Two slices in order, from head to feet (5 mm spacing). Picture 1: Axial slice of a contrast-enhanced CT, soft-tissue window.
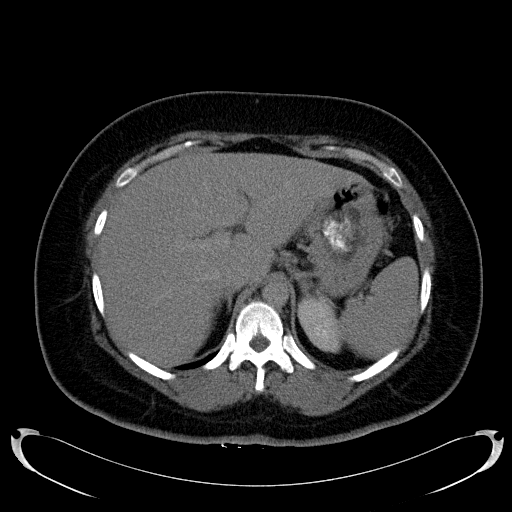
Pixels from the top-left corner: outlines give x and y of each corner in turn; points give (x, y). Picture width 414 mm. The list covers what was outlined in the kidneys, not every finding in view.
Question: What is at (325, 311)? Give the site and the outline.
Answer: Left kidney, 5.4 × 3.3 cm; <outline>325 296 335 304 342 341 338 352 322 351 307 338 297 315 297 306 301 297</outline>.
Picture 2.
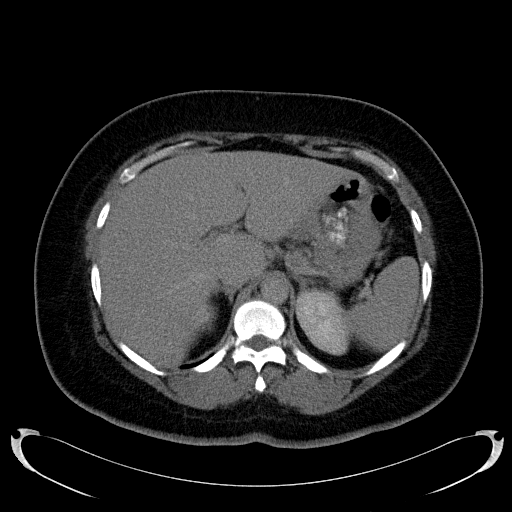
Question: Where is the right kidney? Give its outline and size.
Answer: <outline>207 305 209 310 214 314 213 319 206 325 199 326 198 325 197 314 201 308</outline>, 1.9 cm in long axis.
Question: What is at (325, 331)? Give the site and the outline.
Answer: Left kidney, 6.2 cm in long axis; <outline>317 288 339 295 350 334 347 351 338 355 330 354 314 347 308 339 295 313 299 291</outline>.